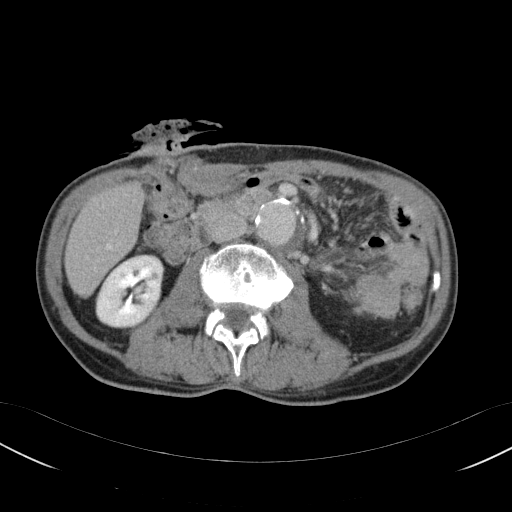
Picture 1: Axial slice of a contrast-enhanced CT, soft-tissue window.
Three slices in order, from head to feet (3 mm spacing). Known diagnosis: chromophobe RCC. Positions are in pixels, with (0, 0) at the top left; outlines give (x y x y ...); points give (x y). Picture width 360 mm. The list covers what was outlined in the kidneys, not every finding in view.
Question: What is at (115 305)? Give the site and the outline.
Answer: Right kidney, 61 × 40 mm; outline (152 255 158 257 163 268 160 296 147 318 127 327 115 327 100 322 95 307 104 279 118 264 133 256).
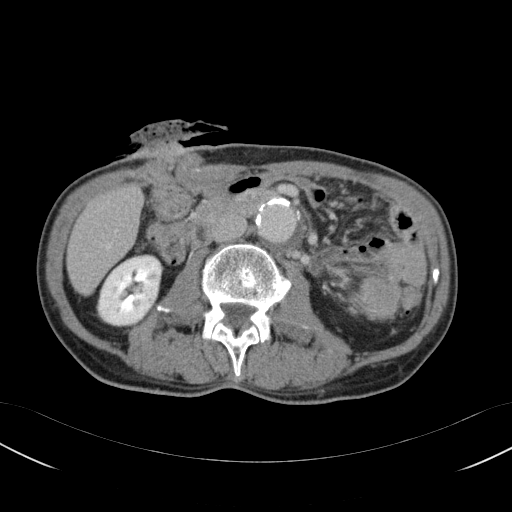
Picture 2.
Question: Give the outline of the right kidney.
Answer: Outline (133 256 156 257 162 268 158 294 143 319 120 326 104 322 97 314 97 303 102 284 111 270), 59 × 38 mm.
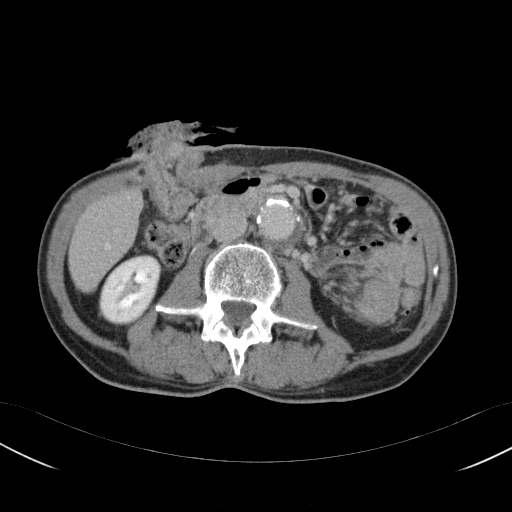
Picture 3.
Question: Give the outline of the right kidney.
Answer: Outline (148 255 155 257 160 266 154 298 142 316 122 324 103 318 99 311 99 299 109 273 120 263 132 257), 56 mm in long axis.